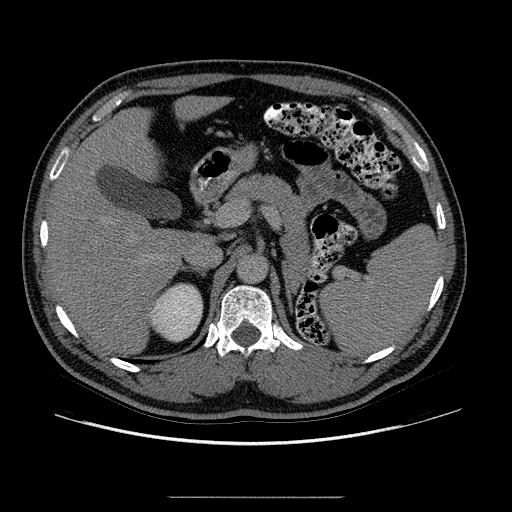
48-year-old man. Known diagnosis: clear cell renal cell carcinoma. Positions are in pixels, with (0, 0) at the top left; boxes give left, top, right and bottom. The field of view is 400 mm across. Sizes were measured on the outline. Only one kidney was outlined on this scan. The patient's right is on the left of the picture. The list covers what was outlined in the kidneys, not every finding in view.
- Right kidney: 4.8 × 4.0 cm; <box>150 283 203 342</box>
Delayed-phase CT, axial slice, soft-tissue window, mean of 5 thin slices.